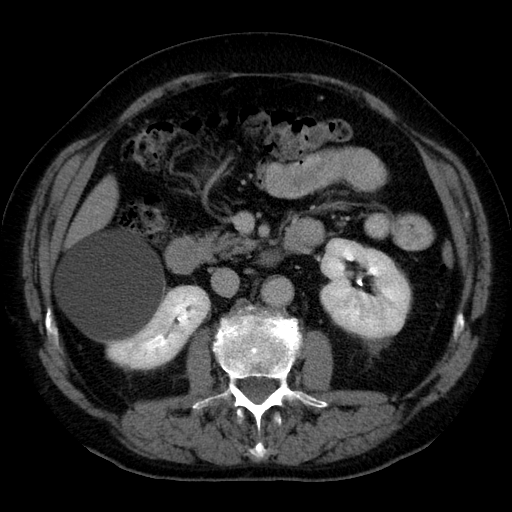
Picture 1: Axial slice of a delayed-phase CT, soft-tissue window.
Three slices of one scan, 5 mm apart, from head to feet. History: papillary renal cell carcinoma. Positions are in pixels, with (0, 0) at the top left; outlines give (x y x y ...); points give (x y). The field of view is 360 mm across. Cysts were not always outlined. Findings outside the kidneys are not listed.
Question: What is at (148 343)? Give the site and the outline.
Answer: Right kidney; outline (180 285 195 285 205 290 210 301 209 313 171 362 154 369 129 370 117 366 107 357 104 343 128 339 143 330 153 317 166 289).
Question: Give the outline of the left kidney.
Answer: Outline (332 238 354 240 377 248 395 261 404 273 412 292 411 307 400 332 389 337 364 339 349 334 332 321 324 310 319 296 321 286 328 281 320 270 320 261 328 240), 82 × 61 mm.
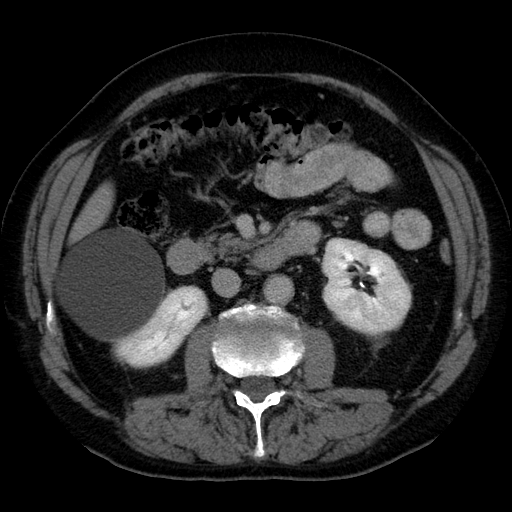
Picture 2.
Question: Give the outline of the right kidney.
Answer: Outline (181 285 194 285 204 291 208 301 205 316 167 361 143 369 132 368 116 361 111 353 110 342 140 330 155 314 165 291).
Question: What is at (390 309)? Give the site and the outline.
Answer: Left kidney, 81 × 59 mm; outline (336 237 357 240 379 248 397 263 410 285 412 294 411 307 398 330 367 336 348 329 334 320 321 296 325 278 321 271 321 260 327 240).
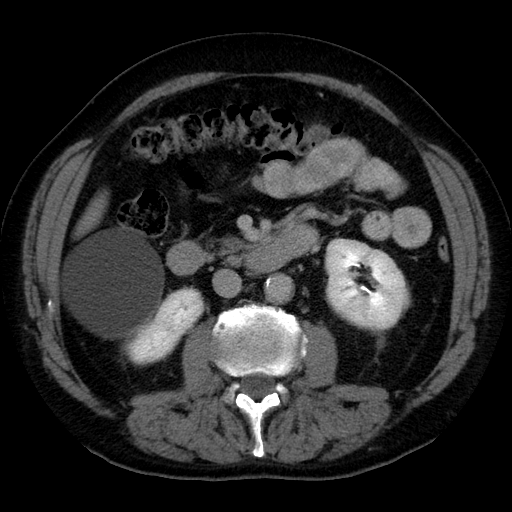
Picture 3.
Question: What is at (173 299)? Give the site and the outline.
Answer: Right kidney; outline (183 287 193 287 201 292 204 301 203 314 182 336 170 355 158 362 143 366 129 362 122 350 123 339 153 318 167 292).
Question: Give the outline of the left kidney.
Answer: Outline (346 238 365 242 371 247 380 248 394 258 409 287 411 303 390 329 381 331 358 329 338 317 327 304 324 297 327 276 324 270 324 255 326 245 331 240), 76 mm in long axis.